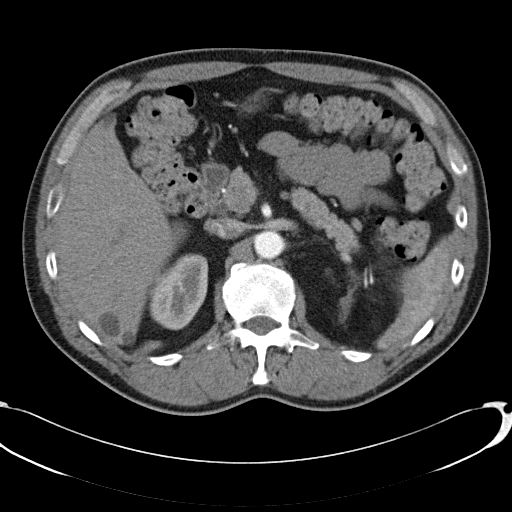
Picture 1: Contrast-enhanced CT (arterial phase), axial slice, soft-tissue window (W 400, L 50).
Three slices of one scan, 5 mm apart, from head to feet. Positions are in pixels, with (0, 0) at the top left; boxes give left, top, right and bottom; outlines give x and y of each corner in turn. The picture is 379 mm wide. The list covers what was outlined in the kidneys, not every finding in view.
The right kidney is seen (61 × 38 mm, mean 80 HU); <outline>187 253 201 254 206 257 208 265 207 291 202 304 193 318 181 328 171 329 162 326 152 319 149 310 150 296 156 280 166 267 181 255</outline>.
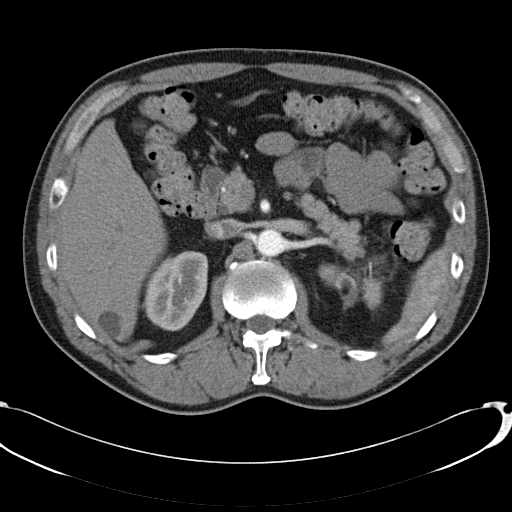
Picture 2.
Right kidney: 64 × 42 mm, averaging 80 HU; <outline>183 251 201 252 208 262 207 287 194 315 176 330 164 329 152 323 146 314 144 301 147 283 158 264 166 257</outline>. The left kidney (part 1 of 2) is seen (about 50 HU); <outline>327 263 346 268 361 278 371 273 382 282 380 303 372 309 363 301 361 292 353 293 346 285 338 289 326 284 318 274 319 265</outline>. The picture shows the left kidney (part 2 of 2), 6 × 2 mm; <box>369 262 371 270</box>.
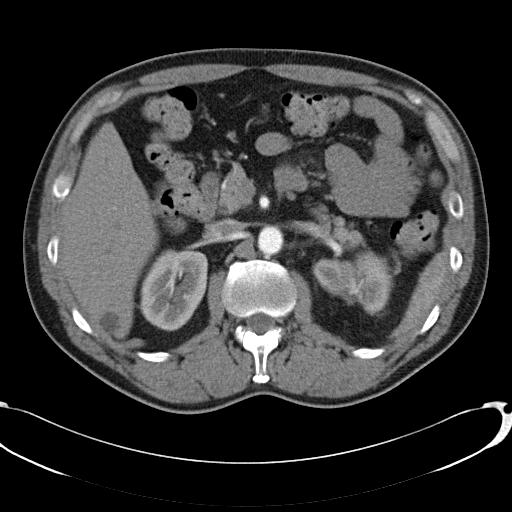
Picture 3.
The picture shows the right kidney, 65 mm in long axis, about 75 HU; <outline>167 249 199 251 207 258 207 281 203 297 193 314 182 326 173 330 166 330 146 320 140 306 142 283 156 256</outline>. The picture shows the left kidney, 62 × 39 mm, mean 70 HU; <outline>368 250 385 258 392 279 386 305 381 311 371 314 352 296 330 294 315 278 313 273 314 262 323 258 353 260 358 253</outline>.